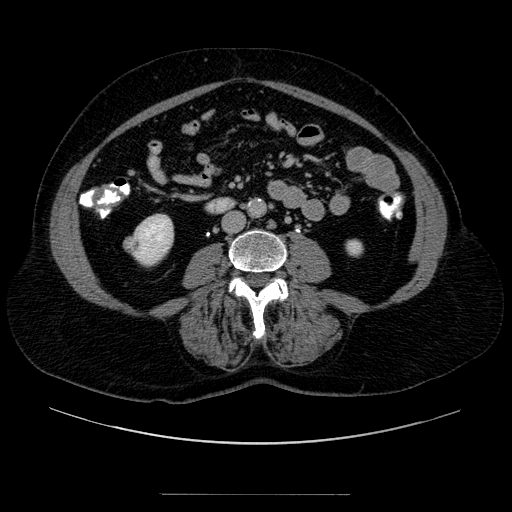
Picture 1: Delayed-phase CT, axial slice, soft-tissue window (W 400, L 90).
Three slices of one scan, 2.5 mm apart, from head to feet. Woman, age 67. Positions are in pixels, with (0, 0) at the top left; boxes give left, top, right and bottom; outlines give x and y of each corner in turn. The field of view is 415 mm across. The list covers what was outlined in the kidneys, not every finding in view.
Right renal mass: 15 mm in long axis, about 100 HU; <outline>129 236 135 236 140 243 138 249 132 253 126 252 122 245 124 238</outline>. Right kidney: 47 mm in long axis, averaging 170 HU; <outline>159 213 165 214 173 224 173 243 164 260 156 266 146 268 136 263 131 255 138 250 140 243 132 235 144 218</outline>. The picture shows the left kidney, 18 mm in long axis, mean 120 HU; <outline>350 239 356 239 362 242 364 246 364 251 359 257 353 257 346 253 344 249 344 244 346 240</outline>.
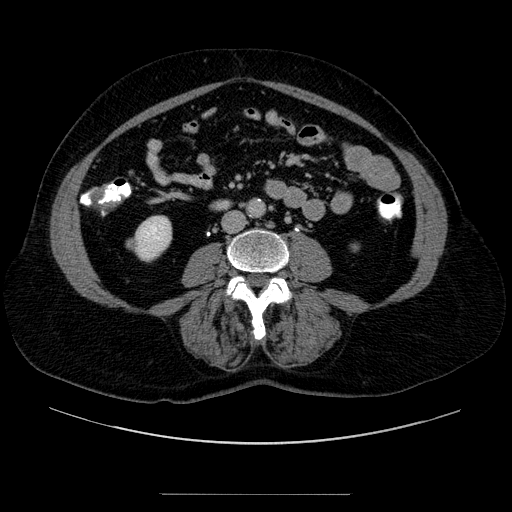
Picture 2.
The picture shows a right renal mass, 12 × 10 mm, about 75 HU; <outline>130 238 134 238 137 242 137 247 134 251 126 248 125 244 125 241</outline>. Right kidney: 41 × 30 mm, mean 170 HU; <outline>157 215 165 216 171 225 171 240 163 253 151 262 145 262 134 253 138 246 134 236 135 231 146 218</outline>. The picture shows the left kidney, 8 mm in long axis, mean 40 HU; <box>350 243 359 251</box>.
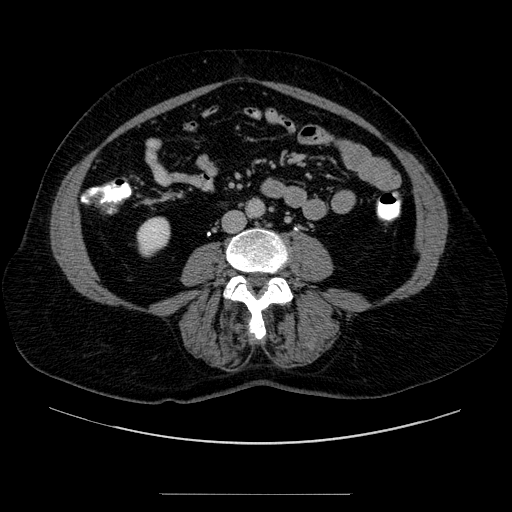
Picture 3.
The right kidney is seen (37 × 27 mm, about 160 HU); <outline>165 217 167 219 170 231 167 244 153 255 148 257 143 256 139 253 136 237 137 231 143 221 148 218</outline>.
Tissue diagnosis of the right renal mass: renal cell carcinoma of the clear cell type.